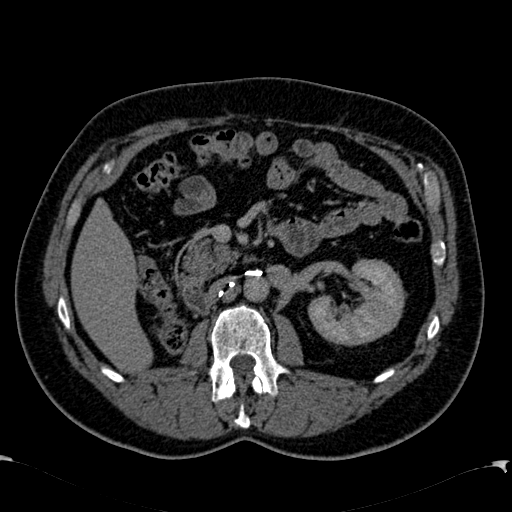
Picture 1: Axial slice of a delayed-phase CT, soft-tissue window (W 450, L 110), mean of 3 thin slices.
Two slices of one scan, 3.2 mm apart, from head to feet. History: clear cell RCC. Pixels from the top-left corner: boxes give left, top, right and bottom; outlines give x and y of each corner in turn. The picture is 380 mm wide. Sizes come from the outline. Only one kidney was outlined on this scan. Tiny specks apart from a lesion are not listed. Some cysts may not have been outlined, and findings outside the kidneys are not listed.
FINDINGS:
1. The left kidney (part 1 of 2) is seen (6 mm in long axis); <box>342 292 348 297</box>.
2. Left kidney (part 2 of 2): 74 × 61 mm, about 95 HU; <outline>361 259 376 259 385 262 398 275 405 293 401 316 396 326 381 337 365 344 348 346 323 339 313 326 307 309 310 302 325 294 333 298 336 306 344 302 354 306 359 303 356 299 360 295 349 287 347 279 340 272 345 268 351 270</outline>.
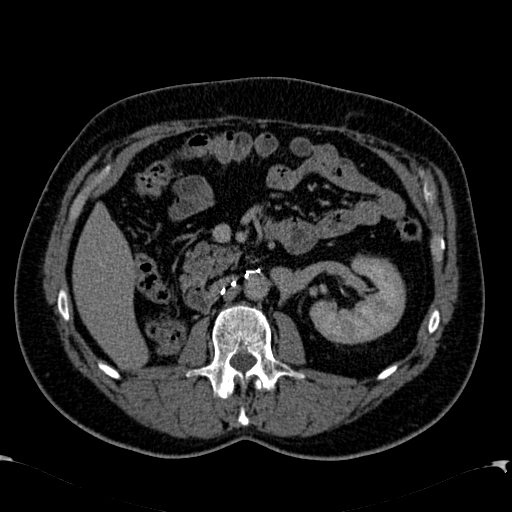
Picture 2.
FINDINGS:
1. The picture shows the left kidney (part 1 of 2), 6 mm in long axis; <box>320 287 326 294</box>.
2. The picture shows the left kidney (part 2 of 2), 75 × 59 mm, averaging 105 HU; <outline>359 255 387 259 398 272 405 290 404 308 396 325 379 337 363 343 342 344 326 339 314 326 309 311 312 303 321 299 332 299 339 307 353 307 362 298 354 288 345 284 341 287 347 295 341 293 339 281 342 283 343 280 338 274 340 269 344 266 350 267 352 260</outline>.